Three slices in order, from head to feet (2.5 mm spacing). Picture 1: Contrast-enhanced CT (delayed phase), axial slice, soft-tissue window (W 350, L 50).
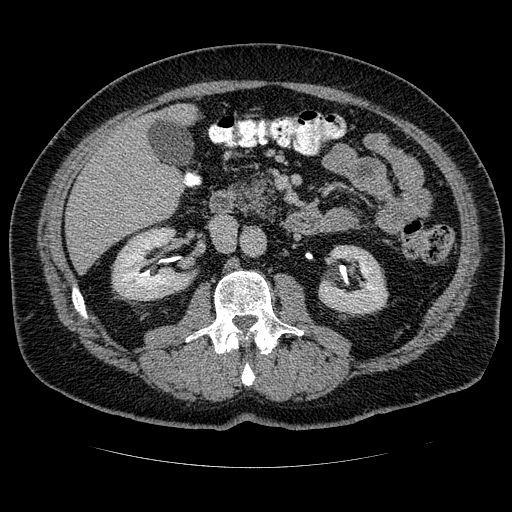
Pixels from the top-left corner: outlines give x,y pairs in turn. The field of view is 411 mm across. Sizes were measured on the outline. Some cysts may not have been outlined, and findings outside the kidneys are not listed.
The right kidney is seen (72 × 56 mm); outline (158,227,174,228,176,233,175,236,182,240,182,244,179,248,167,252,165,256,176,254,190,257,193,267,198,269,192,282,185,289,160,299,137,301,121,298,118,293,113,291,111,284,111,267,120,249,130,237,139,233). The left kidney is seen (63 × 56 mm); outline (352,245,372,254,385,279,388,293,386,306,373,313,351,315,321,303,318,290,323,273,328,268,325,259,335,246).
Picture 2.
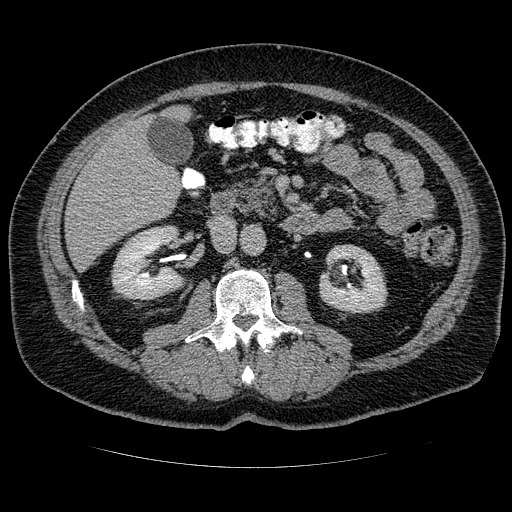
The right kidney is seen (73 × 58 mm); outline (151,227,177,227,182,244,177,248,158,252,152,257,183,251,187,266,176,270,186,279,183,287,148,300,124,298,114,291,111,271,123,242). The left kidney is seen (63 × 54 mm); outline (348,244,360,247,374,257,383,272,387,291,385,305,370,312,352,313,328,305,321,300,319,286,321,272,326,268,326,255,335,245).
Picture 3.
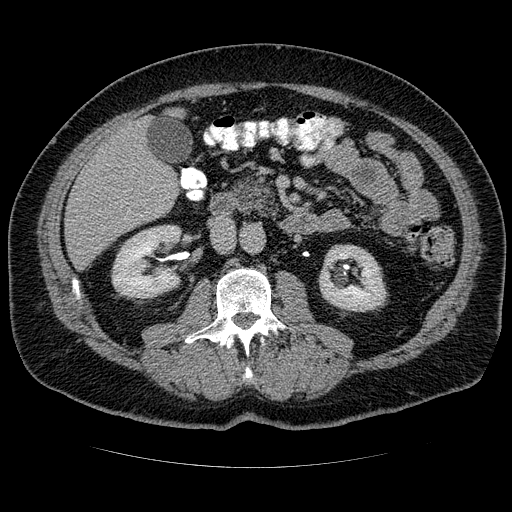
Right kidney: 73 × 57 mm; outline (164,224,178,225,183,246,178,244,169,251,183,252,183,267,176,271,180,279,177,288,146,299,119,295,111,282,111,270,121,244,150,227). Left kidney: 63 mm in long axis; outline (349,244,372,254,381,269,387,292,384,305,363,312,349,311,330,304,322,298,318,280,328,249,335,245).